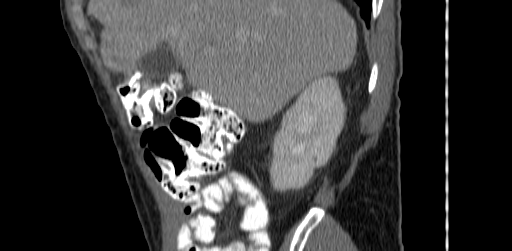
Delayed-phase CT, sagittal reformat, soft-tissue window (W 450, L 110).
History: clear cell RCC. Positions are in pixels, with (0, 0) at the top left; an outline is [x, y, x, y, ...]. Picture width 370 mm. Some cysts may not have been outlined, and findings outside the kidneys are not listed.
The picture shows the right kidney, 93 × 44 mm; outline [332, 76, 337, 80, 346, 107, 343, 129, 332, 155, 325, 165, 314, 171, 302, 188, 275, 191, 270, 181, 269, 169, 273, 140, 282, 114, 313, 80].